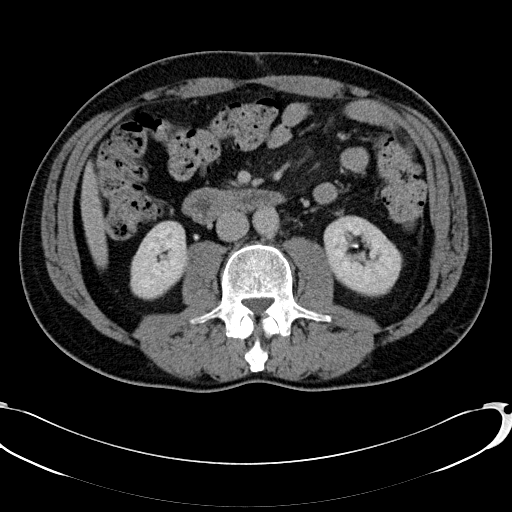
Picture 1: Axial slice of a delayed-phase CT, soft-tissue window.
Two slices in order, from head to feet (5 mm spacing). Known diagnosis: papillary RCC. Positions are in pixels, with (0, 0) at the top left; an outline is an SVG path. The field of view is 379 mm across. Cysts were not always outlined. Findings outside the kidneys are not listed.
The right kidney is seen (63 × 39 mm); outline M162 221H175L182 225L185 235L187 260L183 274L163 296L152 300L142 299L133 295L130 288L132 259L143 237L155 224Z. The left kidney is seen (67 × 50 mm); outline M348 215L364 218L395 245L402 261L398 277L388 293L377 297L364 296L336 281L327 260L323 234L325 227L337 218Z.
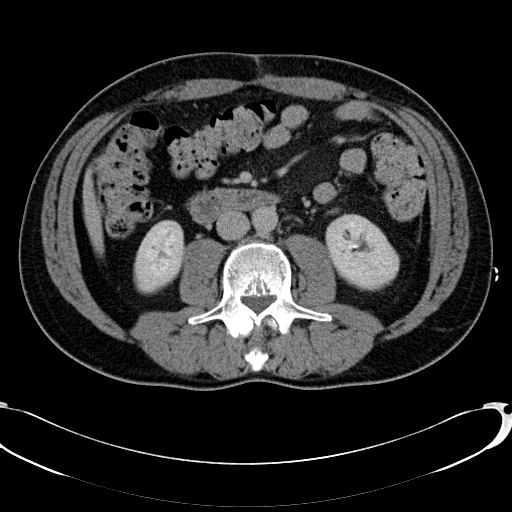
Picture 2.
The right kidney is seen (60 × 35 mm); outline M162 220H173L179 224L183 234L180 270L170 284L158 292L143 294L137 290L133 279L136 253L152 225Z. The picture shows the left kidney, 64 × 47 mm; outline M343 214L363 216L377 225L398 255L396 276L380 290H361L341 279L335 270L325 244V231L330 222Z.